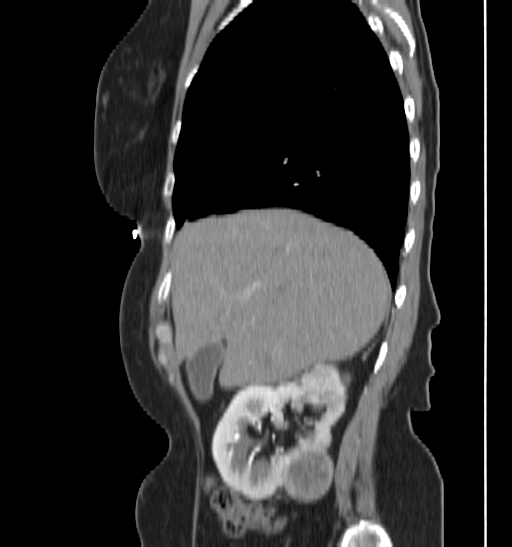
Sagittal reformat of an arterial-phase CT, soft-tissue window (W 400, L 40).
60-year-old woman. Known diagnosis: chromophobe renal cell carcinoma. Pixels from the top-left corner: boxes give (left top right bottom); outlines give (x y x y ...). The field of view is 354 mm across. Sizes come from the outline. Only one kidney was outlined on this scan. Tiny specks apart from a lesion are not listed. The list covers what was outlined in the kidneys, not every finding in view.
- Right kidney (part 1 of 2): 4 × 3 mm; box (271 435 276 440)
- Right kidney (part 2 of 2): outline (314 365 319 365 333 379 328 381 318 378 316 388 329 391 337 384 338 370 346 383 345 407 333 427 331 442 327 450 295 446 295 435 304 432 304 418 320 414 308 403 301 411 294 411 286 404 283 415 289 422 287 428 275 428 269 418 265 416 261 418 260 432 251 425 247 426 245 431 256 441 264 440 264 446 254 457 257 460 263 457 269 458 278 447 286 450 293 448 284 460 281 489 268 498 247 498 224 484 211 454 211 440 220 417 236 392 245 386 276 386 281 382 291 382)
- Mass in the right kidney: 40 mm in long axis, about 45 HU; outline (297 447 314 447 326 452 333 466 333 477 329 489 321 497 307 503 299 502 291 497 281 484 286 457)